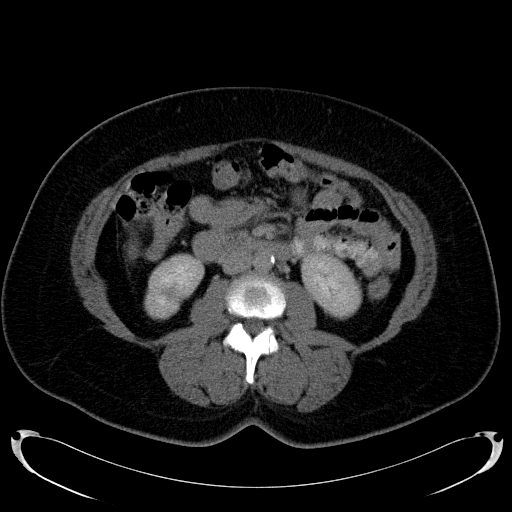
Picture 1: Axial slice of a contrast-enhanced CT, soft-tissue window.
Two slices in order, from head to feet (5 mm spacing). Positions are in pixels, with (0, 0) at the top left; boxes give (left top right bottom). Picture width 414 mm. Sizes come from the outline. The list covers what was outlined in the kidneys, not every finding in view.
FINDINGS:
1. The right kidney is seen (6.2 × 3.7 cm); box (144 253 204 320).
2. The picture shows the left kidney, 6.2 × 4.0 cm; box (301 252 362 319).
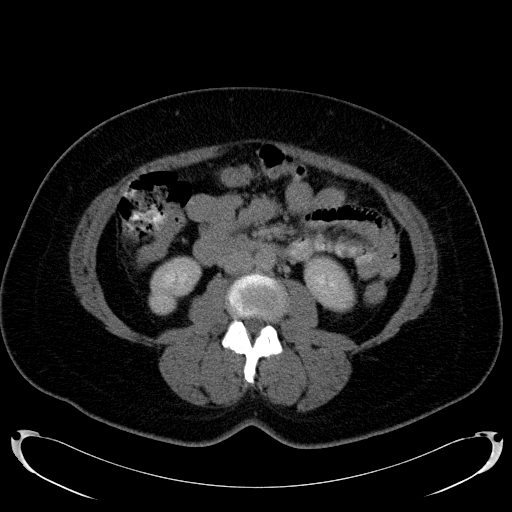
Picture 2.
FINDINGS:
1. The picture shows the right kidney, 5.5 × 3.3 cm; box (148 256 201 315).
2. Left kidney: 5.4 cm in long axis; box (303 255 356 313).